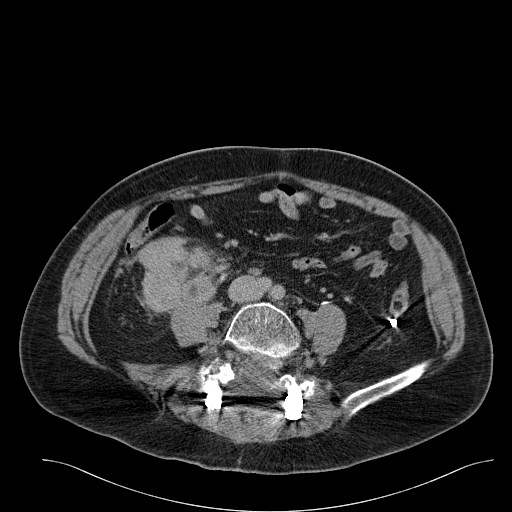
Picture 1: Axial slice of a delayed-phase CT, soft-tissue window (W 400, L 50).
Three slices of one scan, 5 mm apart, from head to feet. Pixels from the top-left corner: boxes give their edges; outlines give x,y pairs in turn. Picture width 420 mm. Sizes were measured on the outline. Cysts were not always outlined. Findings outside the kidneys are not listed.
The picture shows a tumor in the right kidney, 7.6 cm in long axis, mean 70 HU; outline (178,237,185,241,187,249,200,247,212,251,216,264,224,262,227,267,215,271,211,276,216,288,210,300,199,304,184,303,158,313,145,307,142,282,145,270,138,260,138,251,150,241).
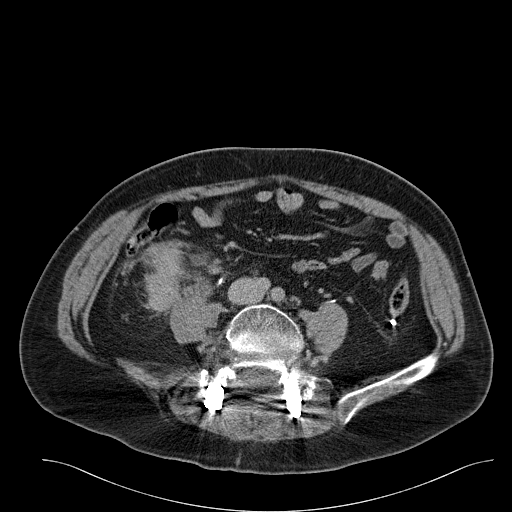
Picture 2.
The picture shows a tumor in the right kidney (part 1 of 2), 6.6 cm in long axis, mean 55 HU; outline (177,240,180,243,186,265,185,278,179,283,181,292,199,277,207,278,212,292,201,303,183,299,160,312,150,308,147,303,144,275,151,270,144,264,141,255,152,243). The picture shows a tumor in the right kidney (part 2 of 2), 1.3 cm in long axis; outline (198,255,205,255,207,258,206,262,199,264,193,263,192,259,193,257).
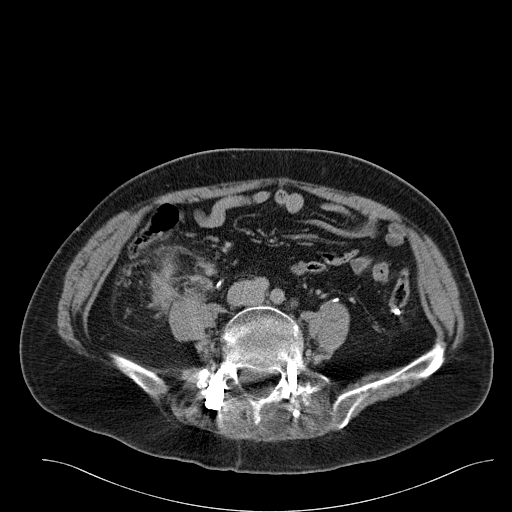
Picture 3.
Outer part of the tumor in the right kidney (part 1 of 2): 5.0 cm in long axis; outline (166,249,173,250,173,260,177,268,172,276,172,285,176,295,168,307,159,308,153,302,151,280,153,274,160,270,159,262,163,254,159,252,164,253). The picture shows the outer part of the tumor in the right kidney (part 2 of 2), 0.8 × 0.7 cm; box (left=194, top=286, right=202, bottom=293).
Pathology of the tumor in the right kidney: clear cell RCC.